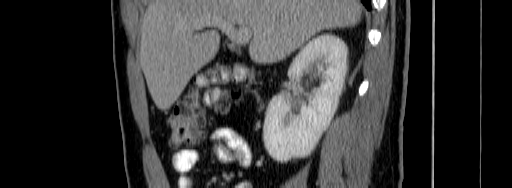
Contrast-enhanced CT, sagittal reformat, soft-tissue window (W 400, L 90).
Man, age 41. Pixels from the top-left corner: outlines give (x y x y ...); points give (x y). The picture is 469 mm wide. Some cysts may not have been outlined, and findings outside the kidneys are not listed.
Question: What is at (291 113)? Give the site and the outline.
Answer: Right kidney, 12.9 × 5.9 cm; outline (332 33 346 43 348 50 347 73 336 111 310 154 278 162 270 157 263 140 265 112 269 101 282 91 288 78 289 65 297 52 315 36).